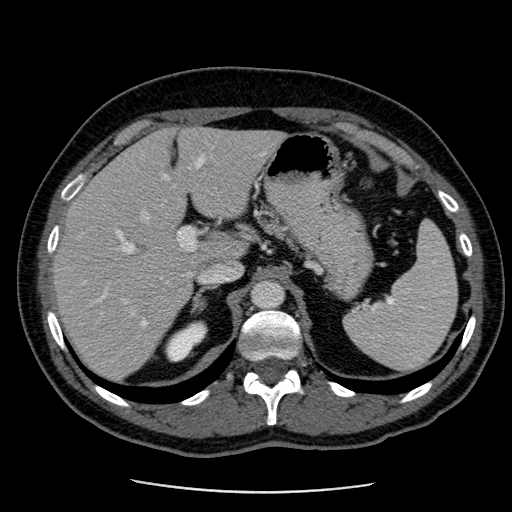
Picture 1: Axial slice of a contrast-enhanced CT, soft-tissue window (W 450, L 110).
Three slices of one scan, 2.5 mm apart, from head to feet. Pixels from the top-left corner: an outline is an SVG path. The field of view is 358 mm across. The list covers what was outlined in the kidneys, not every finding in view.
FINDINGS: Right kidney: mean 230 HU; outline M204 321L207 330L202 341L194 346L187 357L177 362L168 360L164 348L168 337L189 323Z.
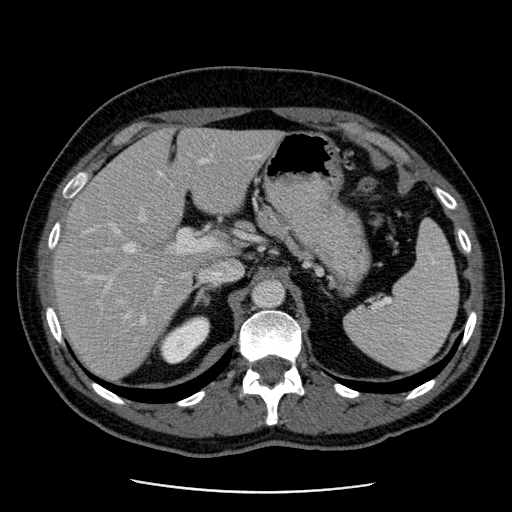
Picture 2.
FINDINGS: The right kidney is seen (44 × 23 mm, mean 230 HU); outline M197 315L207 316L209 322V330L205 341L181 362L170 364L165 362L160 354L159 347L167 331L190 317Z.
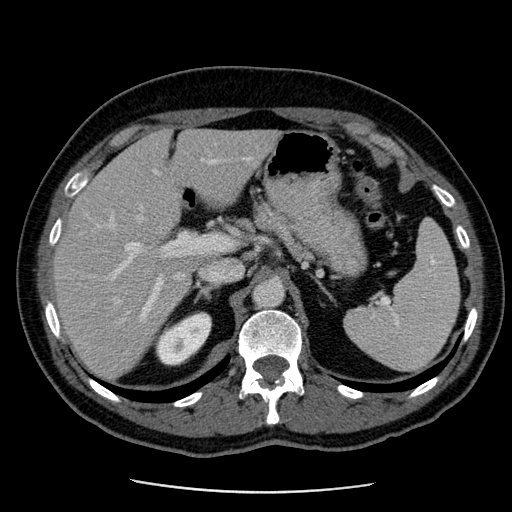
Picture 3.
FINDINGS: Right kidney: 48 mm in long axis, about 230 HU; outline M207 312L211 319V327L200 349L181 364L172 366L162 364L155 353V344L163 329L193 313Z.